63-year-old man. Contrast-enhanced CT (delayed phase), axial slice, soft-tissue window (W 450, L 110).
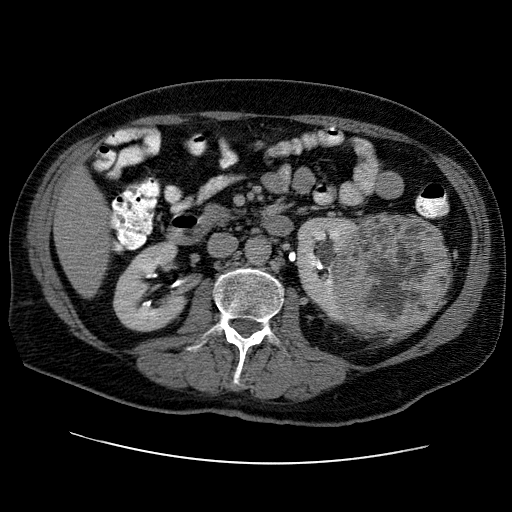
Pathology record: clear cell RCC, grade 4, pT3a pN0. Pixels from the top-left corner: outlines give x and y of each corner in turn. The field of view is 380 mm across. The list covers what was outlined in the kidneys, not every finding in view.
- Right kidney: 71 × 53 mm, averaging 150 HU; <outline>160 243 172 243 176 248 175 267 167 271 157 268 157 277 146 279 151 284 160 285 143 299 151 300 153 306 156 306 157 301 169 293 170 285 176 281 185 298 183 308 173 319 155 329 137 330 126 326 120 322 113 307 119 277 143 250</outline>
- Left kidney: <outline>314 217 343 217 355 223 336 244 330 263 329 293 334 313 338 316 336 320 326 316 306 295 295 262 298 229 304 221</outline>
- Tumor in the left kidney: 102 × 89 mm, averaging 80 HU; <outline>384 212 415 215 439 227 442 232 451 261 450 287 441 308 421 326 410 332 361 332 339 321 335 313 330 287 335 247 340 238 367 215</outline>